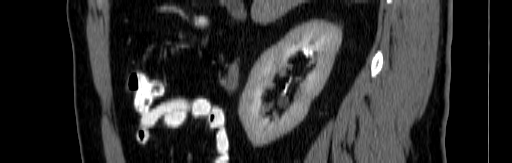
Sagittal reformat of a contrast-enhanced CT (delayed phase), soft-tissue window (W 450, L 110).
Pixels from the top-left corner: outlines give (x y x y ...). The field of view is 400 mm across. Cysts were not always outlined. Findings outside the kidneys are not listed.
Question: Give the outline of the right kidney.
Answer: Outline (323 19 337 23 342 33 339 50 323 88 312 99 305 116 283 136 263 146 252 146 240 120 238 106 253 63 266 48 302 22), about 135 HU.